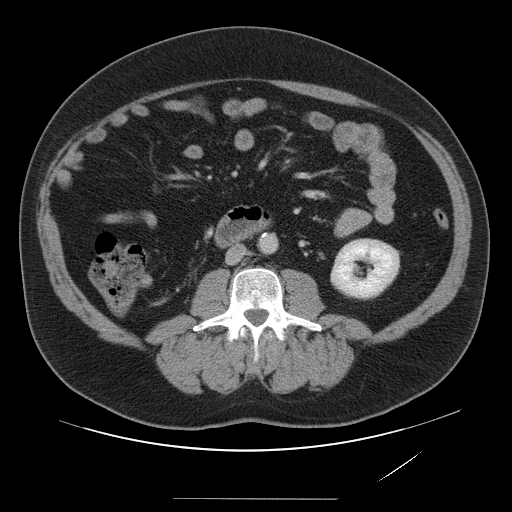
Picture 1: Contrast-enhanced CT, axial slice, soft-tissue window (W 400, L 40).
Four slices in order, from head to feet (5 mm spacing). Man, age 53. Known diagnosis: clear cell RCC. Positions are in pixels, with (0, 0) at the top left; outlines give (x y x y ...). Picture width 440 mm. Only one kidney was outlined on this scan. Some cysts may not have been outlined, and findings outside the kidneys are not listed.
Left kidney: 6.5 × 5.4 cm; outline (354 239 378 239 399 252 400 266 397 275 387 289 374 298 347 297 334 288 330 281 337 252 344 244).
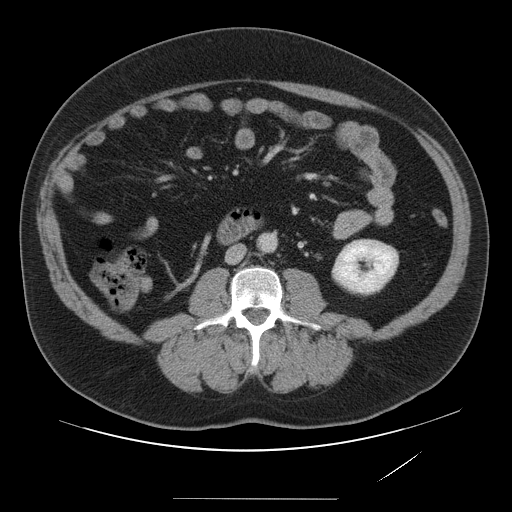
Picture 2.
The picture shows the left kidney, 6.1 × 5.0 cm; outline (360 238 375 239 391 245 398 252 399 259 393 277 380 291 365 296 342 289 333 280 331 272 335 258 342 247).
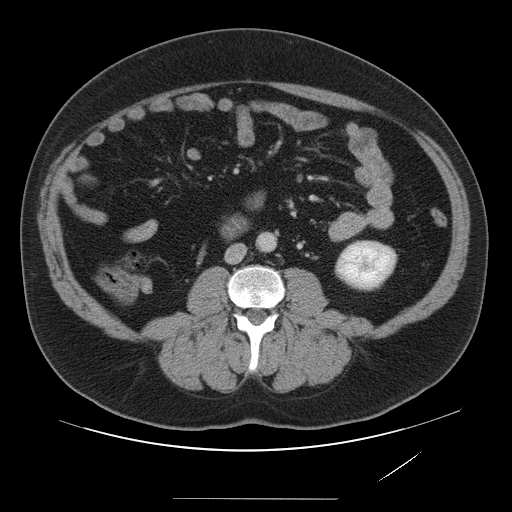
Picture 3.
The left kidney is seen (5.7 cm in long axis); outline (358 240 373 240 386 244 394 249 397 255 392 274 380 287 370 291 350 287 336 277 334 271 341 251 348 244).
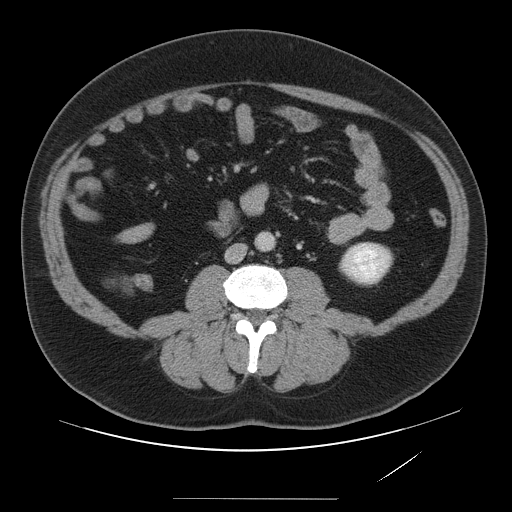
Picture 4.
The left kidney is seen (4.9 × 3.9 cm); outline (361 242 384 245 393 254 393 263 376 284 367 286 355 284 338 268 347 247).